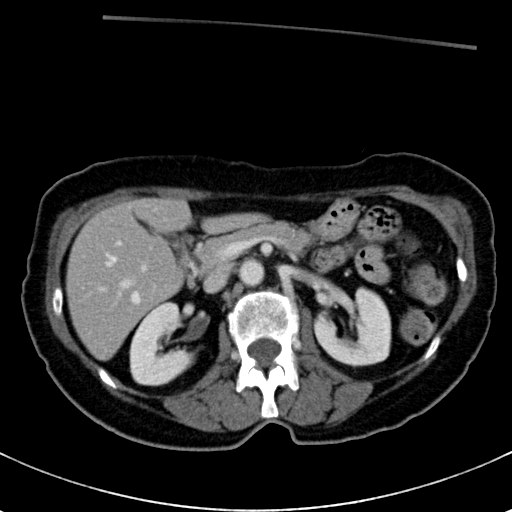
Picture 1: Venous-phase CT, axial slice, soft-tissue window (W 400, L 90).
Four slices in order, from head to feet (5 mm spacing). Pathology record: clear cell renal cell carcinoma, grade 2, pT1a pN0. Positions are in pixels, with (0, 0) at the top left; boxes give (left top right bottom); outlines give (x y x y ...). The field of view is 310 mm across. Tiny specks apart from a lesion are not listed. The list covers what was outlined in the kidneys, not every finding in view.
- Right kidney: 54 mm in long axis, averaging 185 HU; outline (163 303 175 303 181 313 182 326 172 332 170 342 163 347 162 351 176 347 185 348 193 354 193 362 169 382 156 385 137 383 130 370 132 337 150 311)
- Left kidney: 50 × 48 mm; outline (363 287 377 293 387 307 390 319 390 346 388 356 383 361 364 366 353 366 337 361 319 344 315 333 315 323 318 315 328 313 335 323 338 336 346 333 354 338 355 334 349 328 348 313 342 304 347 298 353 297 357 288)
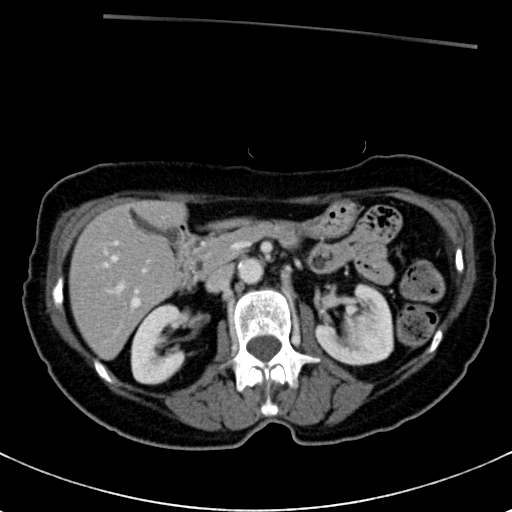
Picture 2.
- Right kidney: 51 × 34 mm; outline (163 305 175 306 185 317 185 326 166 331 169 342 161 348 160 353 177 344 185 353 185 359 181 368 162 382 141 383 135 379 131 370 132 339 137 328 153 310)
- Left kidney: outline (362 284 373 287 387 302 392 318 393 347 388 357 382 361 348 364 338 361 321 347 317 340 316 328 318 324 331 321 339 335 342 332 348 342 363 342 373 329 372 318 366 313 347 316 342 329 343 303 347 297 353 295 355 287)
- Mass in the middle part of the left kidney: 21 mm in long axis, averaging 145 HU; outline (358 313 366 313 372 318 372 330 362 342 353 343 349 342 343 333 343 325 345 318 348 316 357 315)
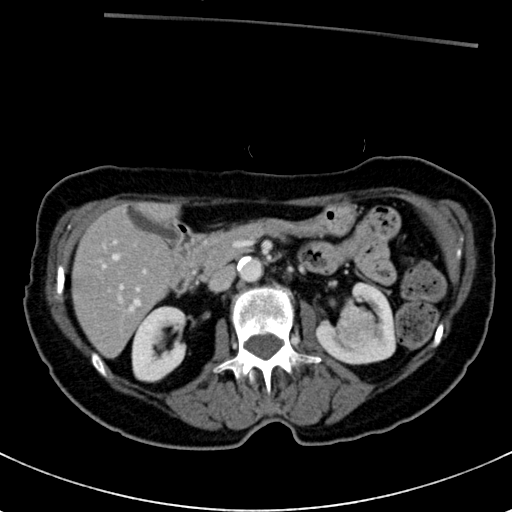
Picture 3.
- Right kidney: 49 × 33 mm; outline (175 307 186 319 181 333 181 340 185 344 182 361 160 379 151 382 141 380 132 370 132 343 137 329 156 308)
- Left kidney: mean 180 HU; outline (363 282 378 287 387 298 392 311 395 348 390 357 380 361 352 364 327 353 319 343 316 332 319 324 327 321 333 325 336 324 338 336 345 347 362 349 374 341 380 330 379 319 369 311 366 303 362 303 367 309 353 305 341 311 345 300 351 295 353 285)
- Mass in the middle part of the left kidney: 28 × 27 mm, about 140 HU; outline (352 306 363 307 373 312 377 317 379 329 377 336 366 347 357 349 350 348 345 346 339 338 337 324 339 316 344 308)
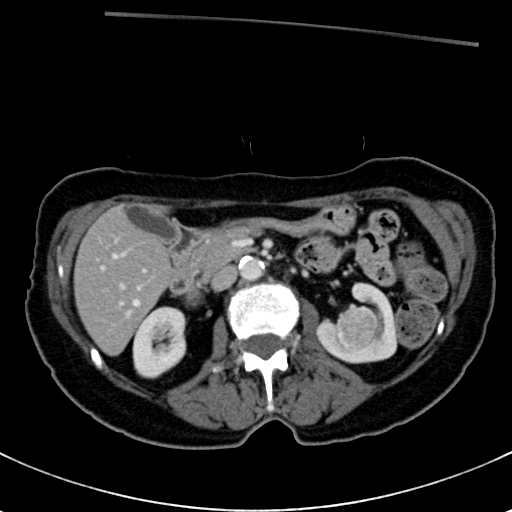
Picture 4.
- Right kidney: 46 × 33 mm; outline (157 308 176 308 185 317 185 353 180 361 165 372 151 378 144 377 137 372 132 357 132 344 137 329)
- Left kidney (part 1 of 2): box (347 303 356 307)
- Left kidney (part 2 of 2): mean 185 HU; outline (357 282 378 288 387 297 392 308 397 348 392 356 379 361 343 361 327 352 317 335 319 324 327 319 336 322 337 336 349 349 366 349 377 340 383 330 378 313 369 305 362 305 354 300 352 295 352 287)
- Mass in the middle part of the left kidney: 29 × 27 mm, about 140 HU; outline (350 306 365 306 372 308 377 313 382 326 382 331 377 340 366 348 349 348 343 344 338 336 337 319 341 312)